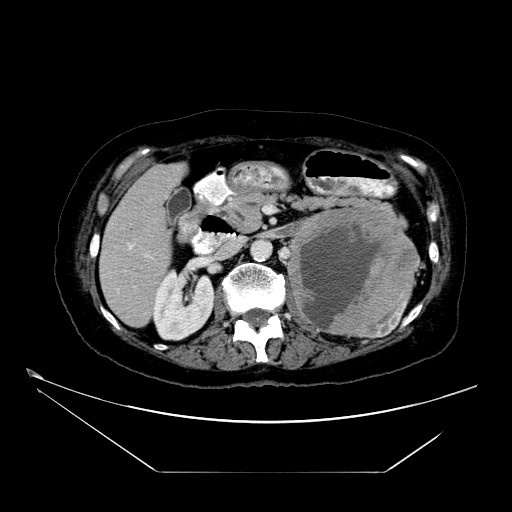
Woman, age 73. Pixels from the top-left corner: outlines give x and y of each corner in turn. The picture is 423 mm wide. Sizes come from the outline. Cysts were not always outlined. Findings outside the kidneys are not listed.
The picture shows the right kidney, 6.4 × 4.9 cm; <outline>172 270 189 276 190 280 184 291 191 289 194 284 192 280 202 275 207 275 213 290 210 316 199 329 182 339 164 339 159 335 153 321 153 307 157 289 168 272</outline>. The region outlined for the tumor in the left kidney is seen; <outline>360 200 379 205 388 217 393 244 413 250 417 257 412 288 407 302 402 310 386 320 376 337 371 338 331 334 302 323 287 268 292 255 291 241 303 220 320 212 347 207</outline>. The picture shows the left kidney, <outline>404 308 396 328 384 336 376 337 386 320</outline>.
Tissue diagnosis of the tumor in the left kidney: renal cell carcinoma of the clear cell type.
Axial slice of a contrast-enhanced CT, soft-tissue window (W 300, L 70).